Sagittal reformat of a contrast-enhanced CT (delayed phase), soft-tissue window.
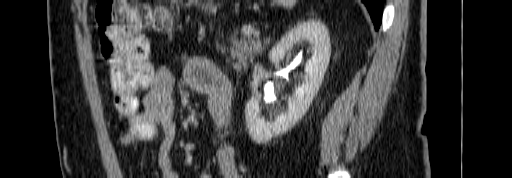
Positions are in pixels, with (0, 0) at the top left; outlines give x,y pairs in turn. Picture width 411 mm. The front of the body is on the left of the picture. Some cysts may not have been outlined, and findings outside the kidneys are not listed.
Left kidney: 11.2 cm in long axis; outline (309,19,319,19,329,31,331,51,318,92,303,118,290,130,267,143,253,142,246,127,245,106,255,89,260,72,272,67,268,57,269,51,297,22).